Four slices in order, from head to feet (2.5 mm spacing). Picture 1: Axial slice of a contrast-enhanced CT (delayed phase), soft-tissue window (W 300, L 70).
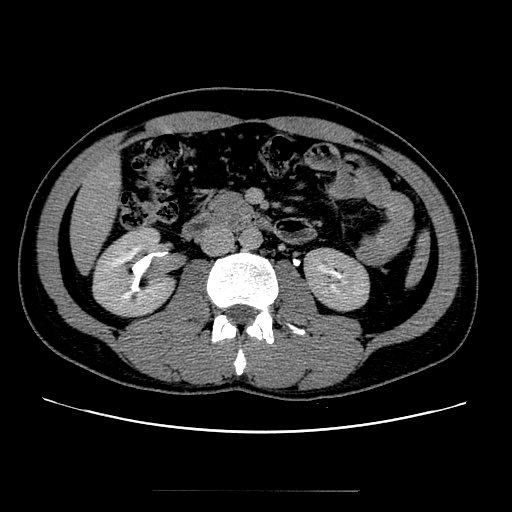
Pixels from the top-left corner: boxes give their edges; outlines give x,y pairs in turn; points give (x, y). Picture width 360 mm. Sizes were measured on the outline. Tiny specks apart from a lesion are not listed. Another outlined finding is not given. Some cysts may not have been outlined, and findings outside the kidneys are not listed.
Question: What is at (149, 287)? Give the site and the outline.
Answer: Right kidney, 68 × 58 mm; outline (139,227,153,227,159,232,162,251,171,269,169,274,175,279,174,289,170,298,151,313,136,317,113,314,99,305,93,295,93,273,97,260,113,241,128,231).
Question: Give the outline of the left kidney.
Answer: Outline (330,247,362,263,369,279,366,303,357,308,341,311,320,302,306,283,303,268,305,254,315,248), 55 × 40 mm, about 110 HU.
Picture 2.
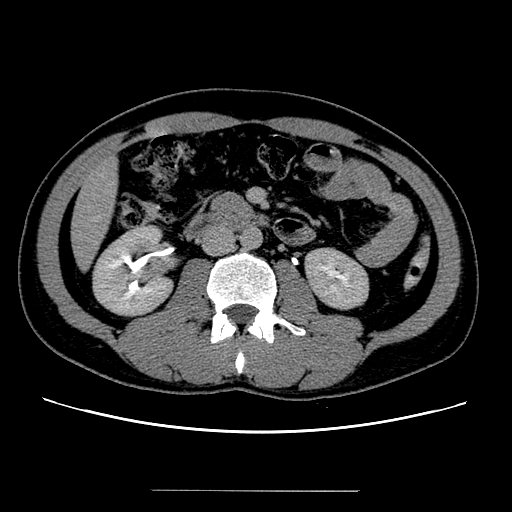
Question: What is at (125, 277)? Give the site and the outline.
Answer: Right kidney, 69 × 57 mm; outline (138,225,156,225,163,232,161,240,170,268,165,275,172,279,173,288,164,302,145,314,125,316,113,313,95,298,92,273,95,263,108,244,127,230).
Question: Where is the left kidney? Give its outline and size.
Answer: Outline (319,247,331,247,356,260,368,277,366,300,361,305,347,309,335,308,321,302,308,283,304,266,305,255), 53 × 38 mm, about 110 HU.
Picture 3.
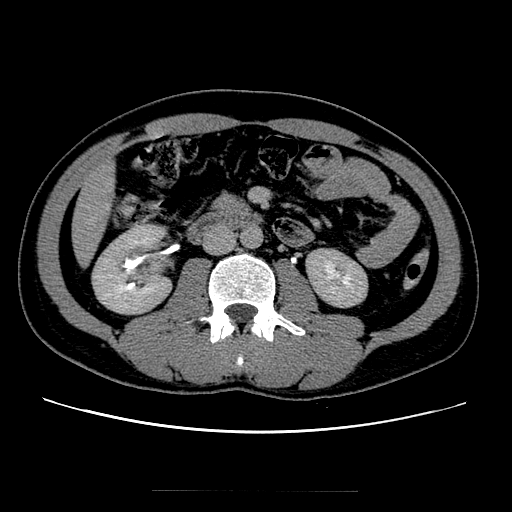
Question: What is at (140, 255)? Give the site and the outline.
Answer: Right kidney, 71 × 56 mm, averaging 115 HU; outline (153,223,165,226,169,240,165,246,166,254,161,261,172,264,164,274,171,278,172,284,169,294,155,307,135,315,116,313,101,304,94,293,91,275,94,264,104,248,134,224).
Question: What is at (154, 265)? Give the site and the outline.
Answer: Outer part of the right renal mass (part 1 of 2), 12 mm in long axis; outline (150,260,157,260,160,262,160,269,153,274,147,272).
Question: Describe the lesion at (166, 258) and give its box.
Answer: Outer part of the right renal mass (part 2 of 2), 8 × 5 mm; box (left=162, top=256, right=172, bottom=262).
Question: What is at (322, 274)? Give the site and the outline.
Answer: Left kidney, 52 mm in long axis, mean 110 HU; outline (320,247,330,247,354,260,362,267,367,276,368,287,365,299,356,305,343,308,322,301,312,288,307,276,305,261,307,254).
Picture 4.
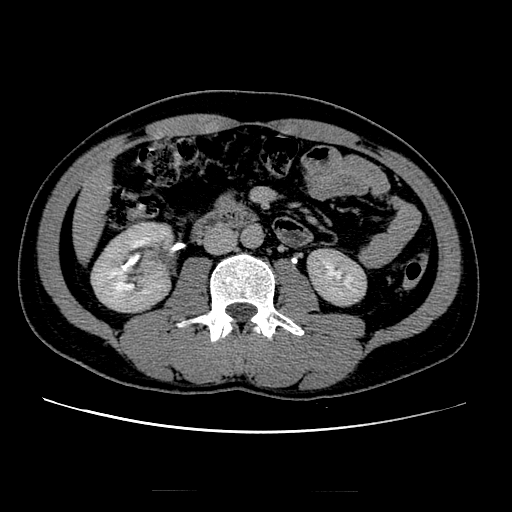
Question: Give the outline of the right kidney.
Answer: Outline (156,222,169,225,174,238,168,249,164,247,145,252,139,268,145,280,170,275,171,288,164,299,148,309,130,314,120,313,101,304,96,297,90,277,103,247,135,223), 73 × 56 mm.
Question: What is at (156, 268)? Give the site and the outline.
Answer: Right renal mass, 28 × 22 mm, about 70 HU; outline (163,248,165,248,167,250,176,254,177,256,175,273,159,278,145,279,140,268,145,252,150,250,160,251).
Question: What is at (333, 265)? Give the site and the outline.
Answer: Left kidney, 50 mm in long axis, mean 115 HU; outline (318,248,333,248,357,262,366,276,367,286,364,298,347,306,338,306,323,299,312,286,307,272,308,254).
Tissue diagnosis of the right renal mass: clear cell RCC.